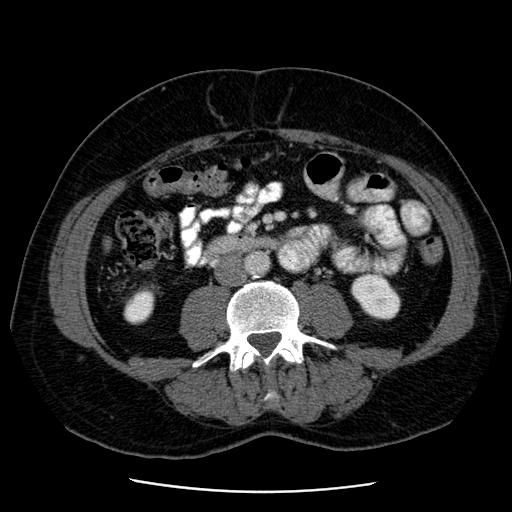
Picture 1: Axial slice of a contrast-enhanced CT, soft-tissue window.
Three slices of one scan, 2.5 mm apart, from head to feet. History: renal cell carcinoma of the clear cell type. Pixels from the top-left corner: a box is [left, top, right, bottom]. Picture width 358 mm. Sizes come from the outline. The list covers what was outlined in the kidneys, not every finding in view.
- Right kidney: 28 × 21 mm; box [122, 288, 154, 325]
- Left kidney: 38 × 27 mm; box [351, 273, 400, 320]
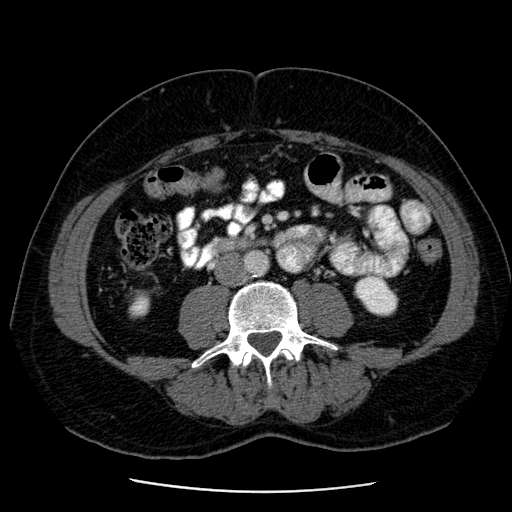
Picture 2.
- Right kidney: 22 mm in long axis; box [127, 292, 150, 320]
- Left kidney: 35 × 23 mm; box [354, 276, 398, 316]
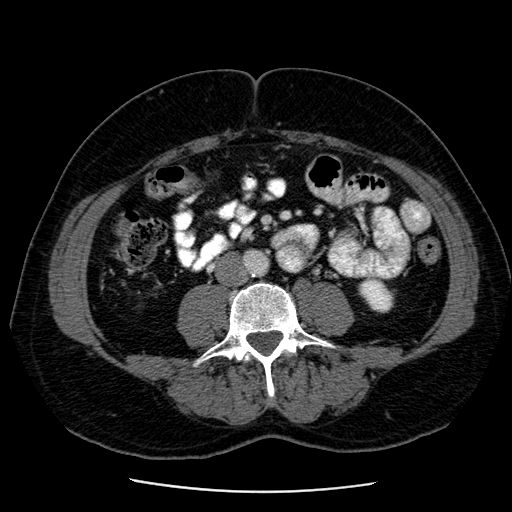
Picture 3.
- Left kidney: 29 × 19 mm; box [358, 280, 394, 312]